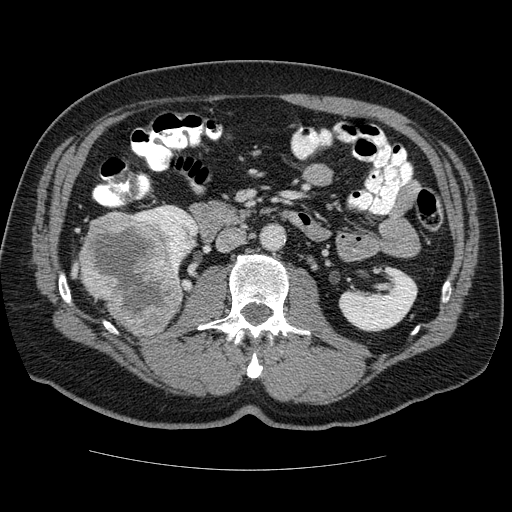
Picture 1: Venous-phase CT, axial slice, soft-tissue window (W 400, L 50).
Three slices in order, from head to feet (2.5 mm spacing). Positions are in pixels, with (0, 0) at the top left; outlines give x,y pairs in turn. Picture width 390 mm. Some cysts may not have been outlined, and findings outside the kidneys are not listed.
[{"finding": "tumor in the right kidney", "details": "100 × 70 mm", "outline": "(109,212,134,215,157,228,177,269,182,291,180,306,163,331,157,334,136,336,118,325,109,314,104,300,89,294,80,279,78,255,90,223)"}, {"finding": "right kidney", "outline": "(169,205,191,216,197,228,195,242,178,270,159,230,135,214)"}, {"finding": "left kidney", "outline": "(386,267,400,270,414,280,416,293,412,305,402,320,388,328,376,331,360,329,348,321,340,307,341,295,350,289,386,292,383,287,390,282,385,271)"}]
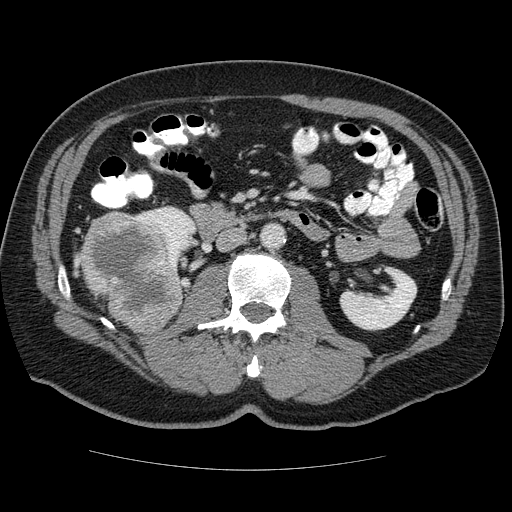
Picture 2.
[{"finding": "tumor in the right kidney", "details": "99 × 68 mm", "outline": "(116,211,137,216,156,227,176,266,182,300,176,314,155,333,135,333,115,320,108,311,107,300,92,293,86,286,80,250,92,221,108,212)"}, {"finding": "right kidney", "outline": "(169,206,182,210,191,219,195,231,190,246,181,256,177,267,159,229,136,215)"}, {"finding": "left kidney", "outline": "(385,267,398,269,415,282,415,297,402,318,391,326,376,330,363,329,352,323,343,311,340,297,348,289,382,295,392,287,389,277,384,271)"}]
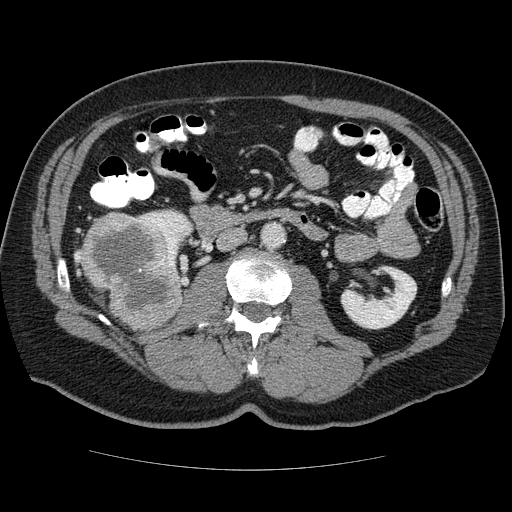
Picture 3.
[{"finding": "tumor in the right kidney", "details": "97 mm in long axis", "outline": "(109,212,138,216,156,226,163,235,174,260,182,300,175,315,157,329,147,332,135,331,120,322,109,312,108,291,96,291,84,275,81,249,84,238,94,219)"}, {"finding": "right kidney", "outline": "(172,209,186,216,193,228,179,249,176,262,160,230,139,216,153,211)"}, {"finding": "left kidney", "outline": "(382,266,399,269,415,281,415,297,405,314,391,325,377,329,365,328,353,322,346,314,341,297,346,289,352,288,364,295,380,297,393,288,390,277,380,271)"}]
The tumor in the right kidney proved to be renal cell carcinoma of the clear cell type.